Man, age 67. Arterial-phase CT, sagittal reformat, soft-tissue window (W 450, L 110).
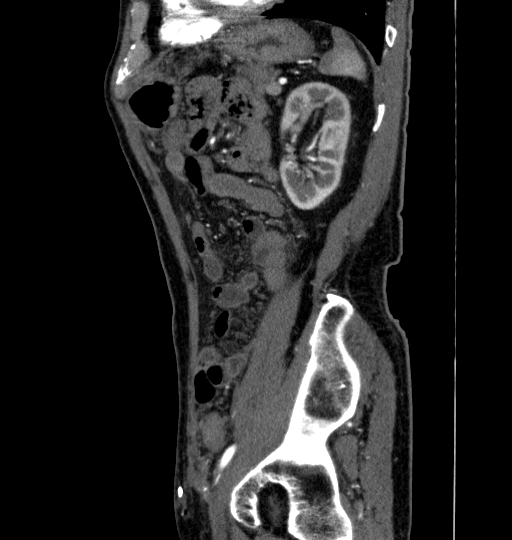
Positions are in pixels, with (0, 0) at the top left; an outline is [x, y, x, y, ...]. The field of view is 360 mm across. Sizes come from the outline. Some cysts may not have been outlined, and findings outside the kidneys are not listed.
The left kidney is seen (91 × 50 mm); outline [313, 81, 327, 83, 346, 95, 351, 121, 345, 160, 336, 188, 319, 206, 303, 209, 292, 204, 280, 177, 279, 165, 284, 153, 280, 123, 291, 91].